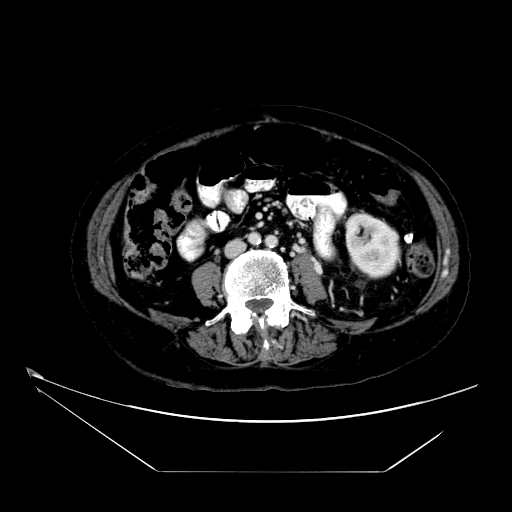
Picture 1: Axial slice of a contrast-enhanced CT, soft-tissue window (W 300, L 70).
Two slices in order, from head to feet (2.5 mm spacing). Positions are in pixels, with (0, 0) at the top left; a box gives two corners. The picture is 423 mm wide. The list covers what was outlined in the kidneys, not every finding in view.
- Left kidney: 59 × 45 mm; box x1=345 y1=213 x2=400 y2=278
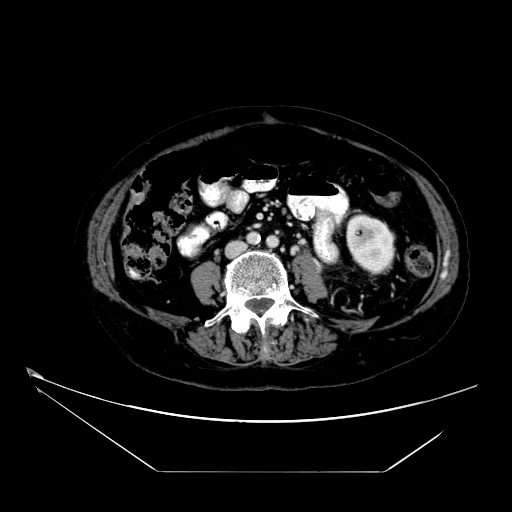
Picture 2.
- Left kidney: 54 × 40 mm; box x1=346 y1=214 x2=395 y2=274